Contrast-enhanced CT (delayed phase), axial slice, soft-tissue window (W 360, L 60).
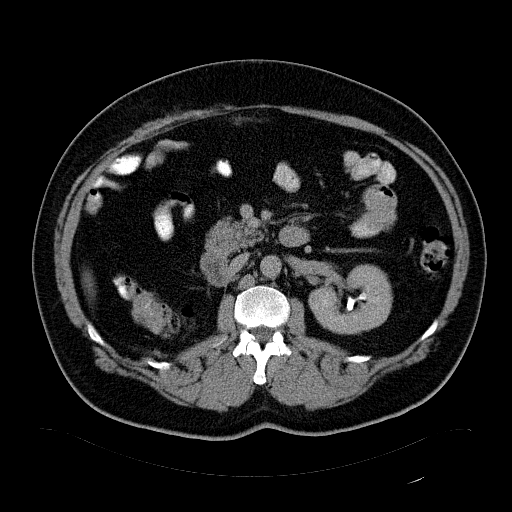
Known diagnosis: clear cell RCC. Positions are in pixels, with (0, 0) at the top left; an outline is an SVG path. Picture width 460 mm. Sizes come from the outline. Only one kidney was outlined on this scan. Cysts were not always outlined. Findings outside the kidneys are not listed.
The picture shows the left kidney, 77 × 59 mm, mean 85 HU; outline M359 265L376 266L386 274L391 286L392 299L386 320L380 325L358 333L346 334L329 330L316 319L308 302L311 291L326 282L338 278H346L348 273Z.